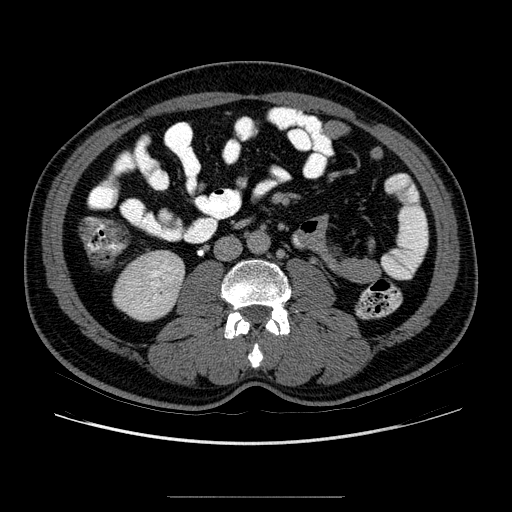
Axial slice of a delayed-phase CT, soft-tissue window, mean of 5 thin slices.
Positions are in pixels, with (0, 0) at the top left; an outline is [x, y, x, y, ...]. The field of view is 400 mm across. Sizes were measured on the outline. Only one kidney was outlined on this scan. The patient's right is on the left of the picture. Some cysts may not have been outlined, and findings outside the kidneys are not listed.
The right kidney is seen (64 mm in long axis); outline [147, 252, 172, 252, 180, 257, 184, 272, 177, 298, 169, 312, 156, 319, 141, 321, 115, 306, 112, 297, 115, 283, 130, 262].